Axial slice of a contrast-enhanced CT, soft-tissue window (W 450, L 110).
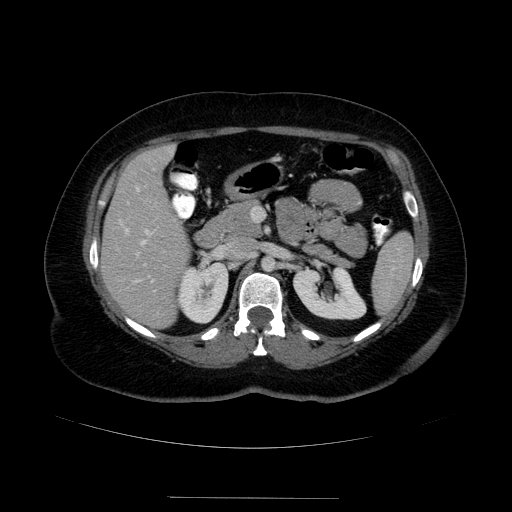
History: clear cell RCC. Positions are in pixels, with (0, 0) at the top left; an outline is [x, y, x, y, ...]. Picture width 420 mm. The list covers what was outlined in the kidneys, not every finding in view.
The right kidney is seen (54 mm in long axis, mean 200 HU); outline [220, 262, 228, 273, 228, 287, 223, 302, 211, 321, 195, 322, 183, 314, 178, 303, 181, 277, 190, 266]. The left kidney is seen (67 mm in long axis, mean 200 HU); outline [336, 267, 344, 269, 349, 273, 366, 305, 365, 313, 352, 319, 330, 319, 312, 313, 294, 290, 294, 274, 306, 268, 320, 271, 323, 274, 323, 279, 317, 286, 319, 293, 324, 290, 326, 283, 329, 283, 332, 293, 334, 294, 337, 290, 330, 272].